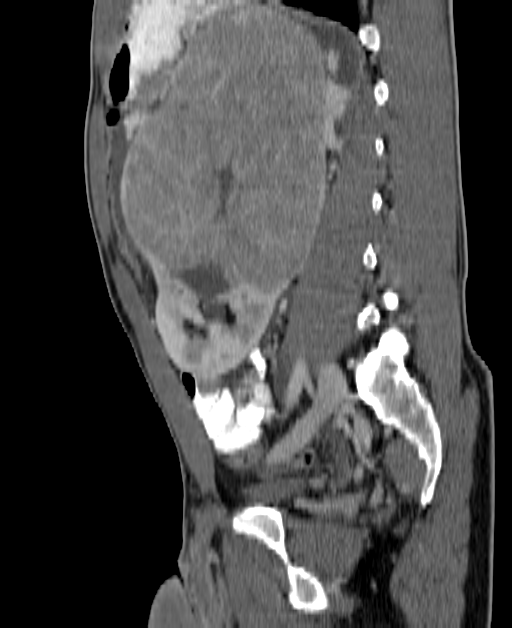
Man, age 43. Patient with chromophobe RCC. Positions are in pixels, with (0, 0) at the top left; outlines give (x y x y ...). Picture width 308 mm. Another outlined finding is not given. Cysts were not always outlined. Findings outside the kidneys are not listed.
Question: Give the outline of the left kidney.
Answer: Outline (154 270 167 279 179 280 200 299 215 299 245 285 252 289 273 289 282 284 287 286 259 341 238 367 211 382 182 372 166 352 154 317 158 292).
Sagittal reformat of a contrast-enhanced CT, soft-tissue window (W 450, L 110).